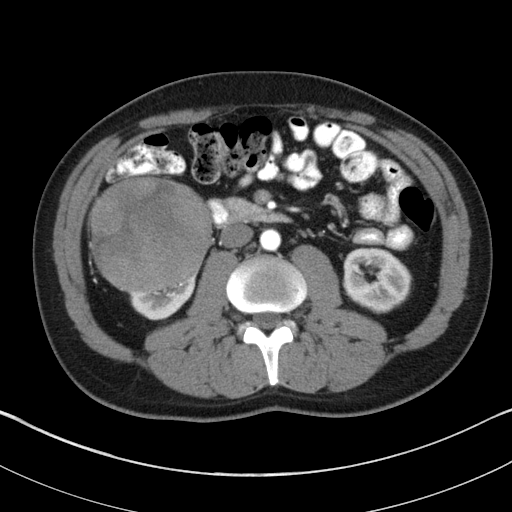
Axial slice of a contrast-enhanced CT (arterial phase), soft-tissue window (W 400, L 50).
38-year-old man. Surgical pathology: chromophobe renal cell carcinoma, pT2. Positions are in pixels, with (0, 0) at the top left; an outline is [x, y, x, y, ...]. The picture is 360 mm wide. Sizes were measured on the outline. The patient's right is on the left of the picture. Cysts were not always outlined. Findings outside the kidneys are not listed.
Tumor in the right kidney: 90 × 83 mm, about 55 HU; outline [139, 177, 167, 178, 187, 186, 202, 197, 210, 216, 212, 241, 197, 273, 177, 287, 153, 292, 127, 292, 116, 288, 102, 276, 90, 247, 92, 233, 88, 224, 88, 214, 95, 199, 113, 184]. Right kidney: outline [196, 274, 189, 299, 169, 317, 148, 319, 138, 313, 130, 303, 128, 293, 174, 289]. Left kidney: 52 × 42 mm, averaging 120 HU; outline [357, 248, 380, 248, 398, 258, 410, 272, 410, 291, 401, 304, 379, 313, 349, 298, 343, 286, 343, 263].